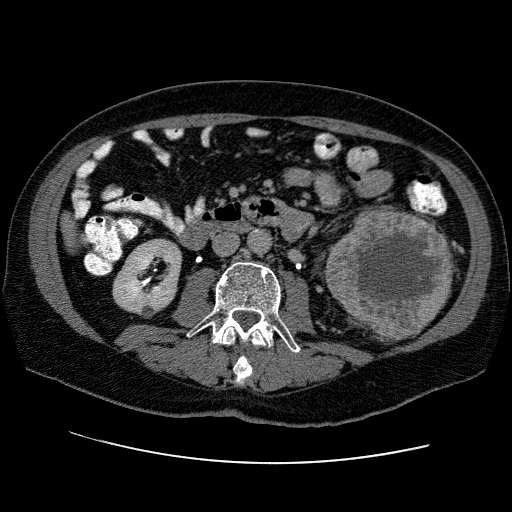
Axial slice of a contrast-enhanced CT (delayed phase), soft-tissue window (W 450, L 110).
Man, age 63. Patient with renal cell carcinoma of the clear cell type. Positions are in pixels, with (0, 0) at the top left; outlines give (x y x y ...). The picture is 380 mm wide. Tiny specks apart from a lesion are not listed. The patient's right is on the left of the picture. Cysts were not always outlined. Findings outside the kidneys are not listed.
The picture shows the right kidney, 62 mm in long axis, mean 165 HU; outline (161 238 169 240 178 248 181 255 176 291 172 300 155 312 149 304 142 306 139 314 119 306 113 298 112 288 114 279 127 256 136 247 149 240). Mass in the left kidney: 103 mm in long axis, about 65 HU; outline (366 207 392 208 431 220 446 237 454 265 450 294 435 318 413 337 396 341 381 337 348 314 332 297 327 286 324 271 329 248 352 228 355 217).